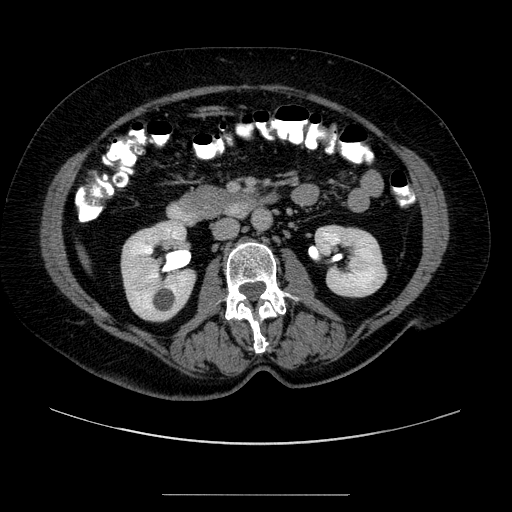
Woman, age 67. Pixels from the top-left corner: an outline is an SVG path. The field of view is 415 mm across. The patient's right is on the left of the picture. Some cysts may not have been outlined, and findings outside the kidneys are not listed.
FINDINGS:
1. Right kidney: 8.5 cm in long axis; outline M175 220L186 229V240L191 255L188 266L195 271L196 277L187 301L176 315L164 321L146 320L133 312L126 298L120 271L121 249L124 242L136 231L159 221Z.
2. A cyst in the middle part of the right kidney is seen (2.1 × 1.8 cm, about 30 HU); outline M161 288H166L171 290L175 298L174 303L170 309L166 311H160L155 309L152 302V299L155 292Z.
3. Left kidney: 7.0 cm in long axis; outline M333 224L358 228L372 234L377 241L387 272L381 287L361 297L343 296L330 291L326 282L327 265L315 245L314 237L317 228Z.
Axial slice of a delayed-phase CT, soft-tissue window (W 400, L 90).